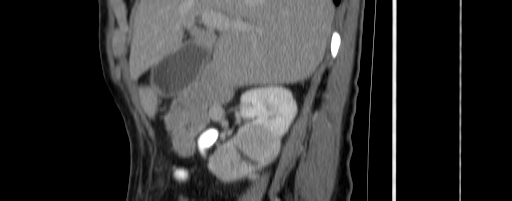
Contrast-enhanced CT, sagittal reformat, soft-tissue window (W 450, L 110).
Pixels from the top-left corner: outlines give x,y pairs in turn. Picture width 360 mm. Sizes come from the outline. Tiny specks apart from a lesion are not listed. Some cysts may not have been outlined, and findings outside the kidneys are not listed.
- Right kidney (part 1 of 2): outline (210,154,208,166,212,174,207,167,208,159)
- Right kidney (part 2 of 2): 50 × 44 mm; outline (264,86,282,86,292,92,298,109,281,142,277,135,259,123,247,124,234,133,234,109,242,92)
- Tumor in the right kidney: 53 × 34 mm; outline (247,124,260,124,278,136,281,145,275,159,244,179,224,183,215,176,209,166,210,156,216,145)
The tumor in the right kidney proved to be clear cell RCC.